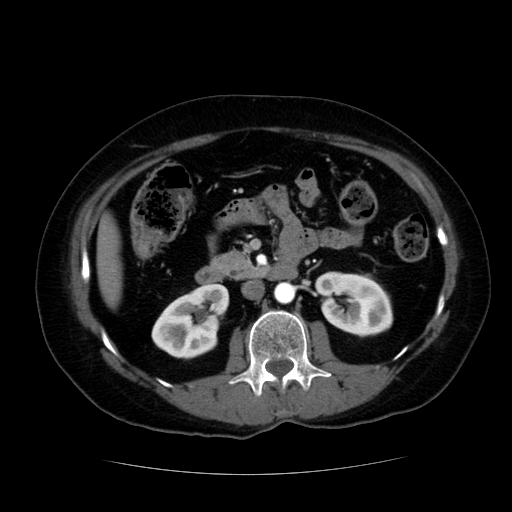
Picture 1: Axial slice of a contrast-enhanced CT, soft-tissue window (W 450, L 110).
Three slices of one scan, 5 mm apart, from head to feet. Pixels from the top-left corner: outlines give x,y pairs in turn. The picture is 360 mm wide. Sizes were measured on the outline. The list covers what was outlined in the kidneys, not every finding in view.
| Finding | Details | Position |
|---|---|---|
| Right kidney | 6.4 × 4.4 cm | outline (220,284,227,288,228,304,220,321,217,343,213,349,194,357,182,358,167,354,152,340,152,326,163,308,178,296,204,285) |
| Left kidney | 6.2 × 4.3 cm | outline (328,271,365,274,374,278,389,295,393,322,387,330,367,336,358,336,338,329,327,322,322,314,321,296,317,294,315,287,318,276) |
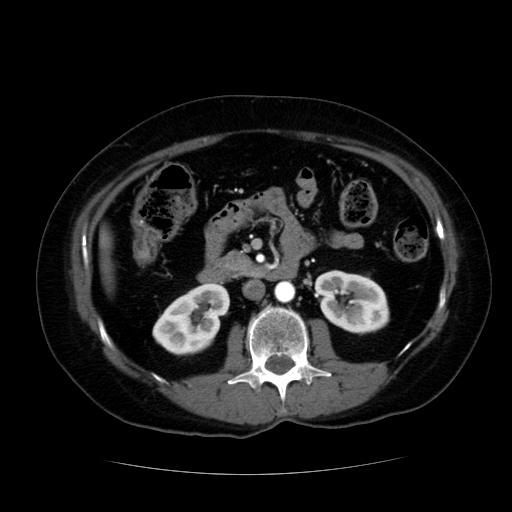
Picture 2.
| Finding | Details | Position |
|---|---|---|
| Right kidney | 6.2 cm in long axis | outline (214,284,225,287,229,296,227,314,221,318,219,330,209,347,195,353,175,354,167,351,152,336,152,327,159,315,178,296,199,285) |
| Left kidney | 6.0 × 4.1 cm | outline (331,270,370,277,385,293,389,312,387,324,377,331,360,334,343,330,323,315,316,297,316,278) |
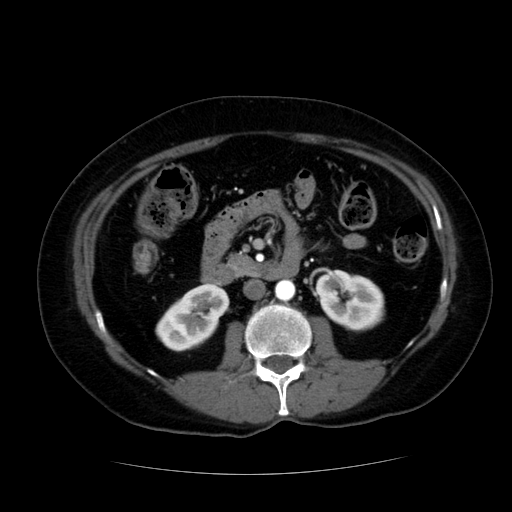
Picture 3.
| Finding | Details | Position |
|---|---|---|
| Right kidney | 5.9 × 3.6 cm | outline (209,284,225,289,229,301,228,308,211,337,201,345,183,351,174,351,163,346,155,329,167,307,183,293,199,285) |
| Left kidney | 5.5 cm in long axis | outline (337,269,370,278,384,296,383,320,371,329,353,331,327,318,315,292,318,277,328,270) |